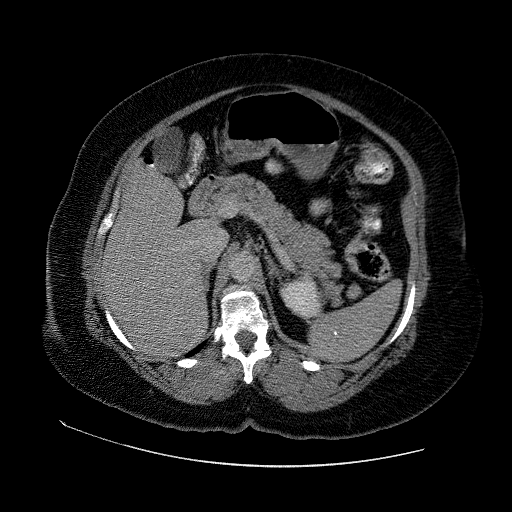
Axial slice of a contrast-enhanced CT (delayed phase), soft-tissue window (W 400, L 90).
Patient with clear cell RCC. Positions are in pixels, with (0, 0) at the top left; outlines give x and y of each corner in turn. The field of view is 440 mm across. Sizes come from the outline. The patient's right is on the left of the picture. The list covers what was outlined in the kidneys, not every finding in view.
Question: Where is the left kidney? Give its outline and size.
Answer: <outline>295 278 313 280 325 302 323 310 315 317 300 318 285 306 279 293 280 286</outline>, 42 × 34 mm, averaging 135 HU.